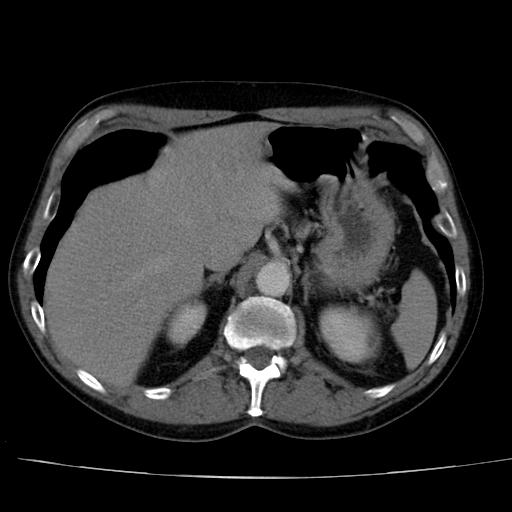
Picture 1: Axial slice of a contrast-enhanced CT, soft-tissue window (W 450, L 110).
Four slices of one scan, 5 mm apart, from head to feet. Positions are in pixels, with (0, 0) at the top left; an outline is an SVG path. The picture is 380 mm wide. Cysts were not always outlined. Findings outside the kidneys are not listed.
The right kidney is seen (4.0 × 2.4 cm, mean 115 HU); outline M194 300L202 301L206 306V314L200 329L183 347H176L166 336L168 320L178 305Z. Left kidney: 5.3 × 4.0 cm; outline M333 304L352 305L372 316L380 339L376 357L362 363H354L332 354L321 336L319 317L325 307Z.
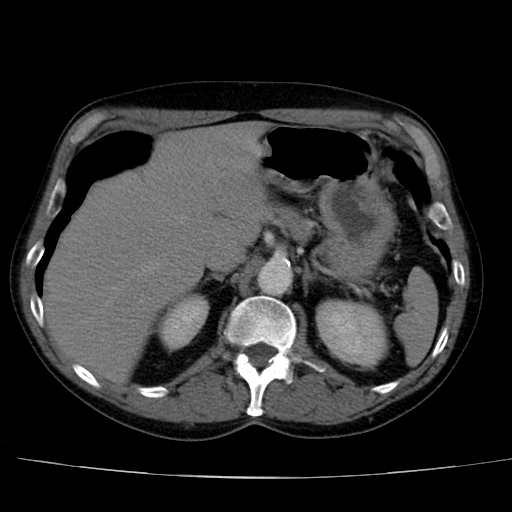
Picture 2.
The right kidney is seen (4.9 × 3.0 cm, averaging 135 HU); outline M191 293L204 295L209 308L199 332L183 347L172 351L165 349L157 332L159 322L168 307Z. The picture shows the left kidney, 6.3 cm in long axis, about 135 HU; outline M337 298L365 302L379 312L386 328L388 348L387 354L374 367L364 368L331 356L319 337L315 319L317 306L323 300Z.
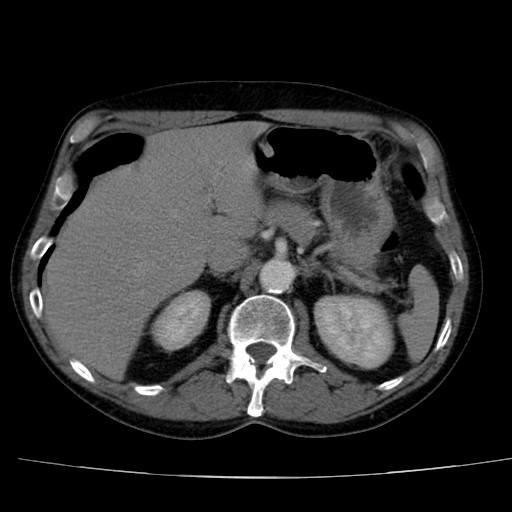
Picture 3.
Right kidney: 5.4 × 3.4 cm, mean 135 HU; outline M191 289L204 291L210 298V309L202 333L189 345L171 352L155 345L150 332L151 324L168 300Z. Left kidney: 6.9 cm in long axis, about 145 HU; outline M356 293L380 300L387 311L393 331L394 344L389 358L375 368L365 369L348 364L331 354L321 340L315 323L314 306L318 298L325 295Z.
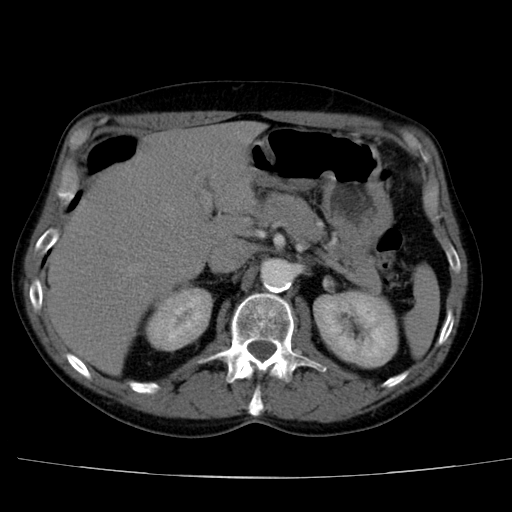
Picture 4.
Right kidney: 5.9 cm in long axis, averaging 140 HU; outline M190 285L209 291L213 300L207 328L195 342L171 352L151 346L145 335V325L159 299Z. The picture shows the left kidney, 7.2 × 5.7 cm, averaging 140 HU; outline M350 289L383 296L397 319V351L385 364L374 368H363L339 359L327 348L315 323L313 305L316 297L325 293Z.